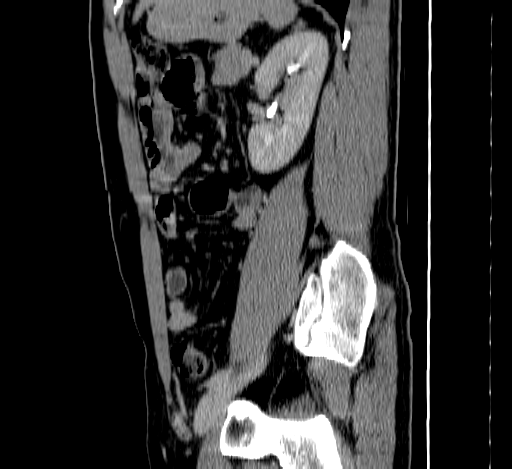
Sagittal reformat of a delayed-phase CT, soft-tissue window.
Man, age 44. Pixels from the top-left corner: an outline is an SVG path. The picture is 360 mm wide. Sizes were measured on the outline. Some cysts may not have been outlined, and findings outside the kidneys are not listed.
- Left kidney: 109 mm in long axis; outline M296 29H315L325 37L329 58L308 130L290 162L272 173H259L250 162L247 151L248 132L252 124L260 119L266 104L256 95L255 71L278 40Z